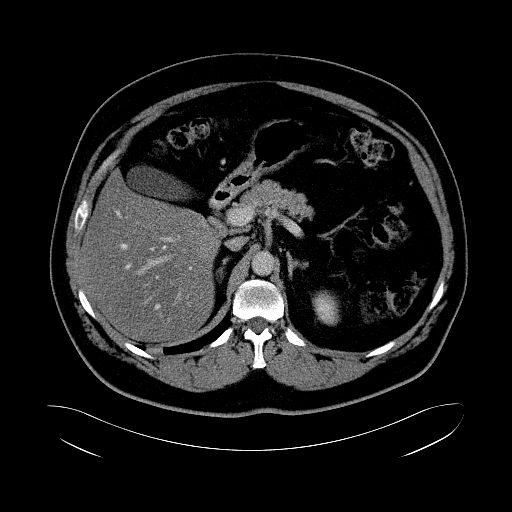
Contrast-enhanced CT (venous phase), axial slice, soft-tissue window (W 300, L 70).
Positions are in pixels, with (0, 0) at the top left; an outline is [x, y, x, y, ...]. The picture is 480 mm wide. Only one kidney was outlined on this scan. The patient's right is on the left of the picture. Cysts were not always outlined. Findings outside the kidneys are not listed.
Left kidney: 3.5 × 2.3 cm; outline [326, 290, 333, 295, 337, 302, 338, 320, 333, 325, 328, 325, 321, 321, 315, 313, 312, 299, 314, 294, 318, 291].